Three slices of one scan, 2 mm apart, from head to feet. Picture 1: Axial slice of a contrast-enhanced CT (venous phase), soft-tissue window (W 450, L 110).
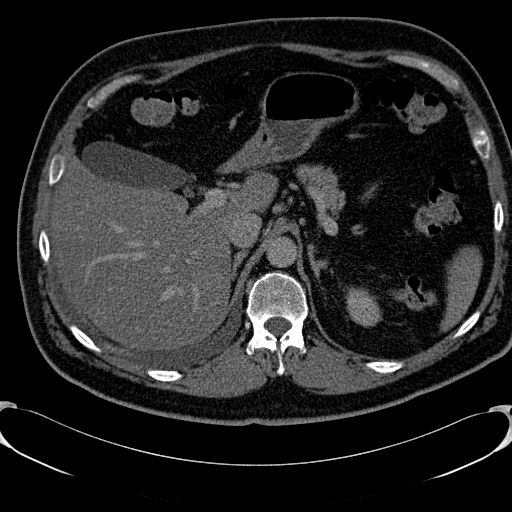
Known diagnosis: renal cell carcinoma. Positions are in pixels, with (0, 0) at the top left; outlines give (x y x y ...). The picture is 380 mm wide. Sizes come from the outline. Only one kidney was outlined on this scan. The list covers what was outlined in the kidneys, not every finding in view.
FINDINGS: The picture shows the left kidney, 3.5 × 2.5 cm, averaging 90 HU; outline (351 286 356 288 362 287 368 289 371 294 376 296 382 313 381 320 374 325 366 326 352 320 347 309 345 297 347 287).
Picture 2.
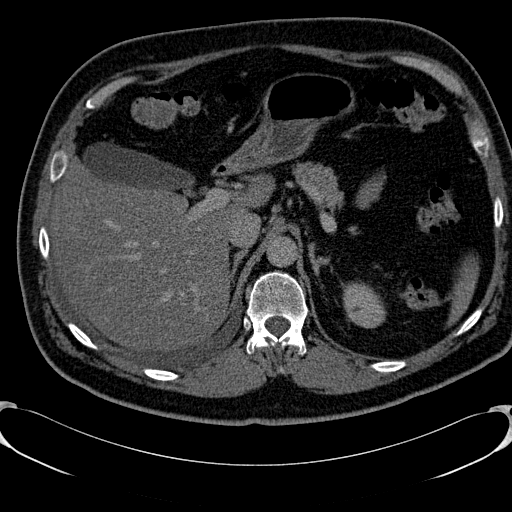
FINDINGS: Left kidney: 3.9 × 2.8 cm, about 100 HU; outline (352 282 363 283 373 288 384 307 384 321 376 326 366 327 350 320 344 306 344 285).
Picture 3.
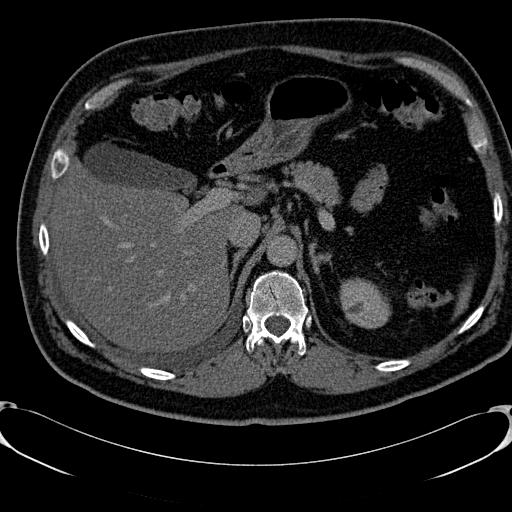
FINDINGS: The picture shows the left kidney, 4.4 × 3.3 cm, mean 100 HU; outline (358 277 368 280 377 286 388 299 391 309 391 314 386 323 377 327 369 328 358 325 346 318 340 299 341 285 344 280).